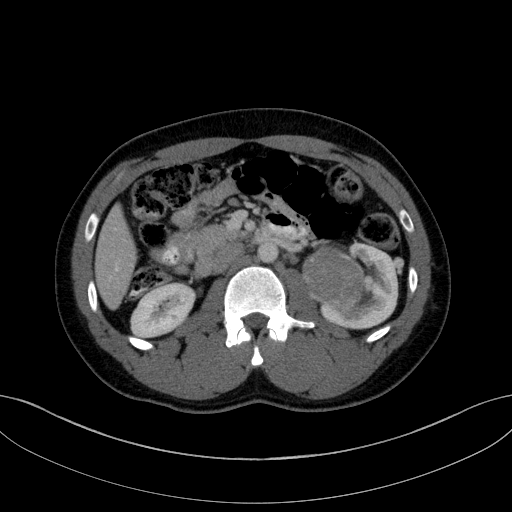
Picture 1: Venous-phase CT, axial slice, soft-tissue window (W 450, L 110), mean of 3 thin slices.
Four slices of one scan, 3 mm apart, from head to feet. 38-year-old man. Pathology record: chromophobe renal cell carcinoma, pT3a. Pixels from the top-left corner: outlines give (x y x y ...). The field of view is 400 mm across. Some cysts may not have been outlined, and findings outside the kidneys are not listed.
Right kidney: 59 × 35 mm, averaging 175 HU; outline (174 282 183 283 193 289 195 296 193 304 184 321 173 330 153 337 141 337 133 334 131 316 138 301 156 287). Left renal mass: 54 × 46 mm, mean 85 HU; outline (322 246 337 247 357 261 362 269 363 289 357 302 348 309 337 309 309 295 301 274 302 263 308 254). Left kidney: outline (355 242 390 254 396 268 398 284 396 306 392 314 382 323 362 329 348 328 328 321 321 313 318 301 344 311 353 307 364 288 363 269 344 251).
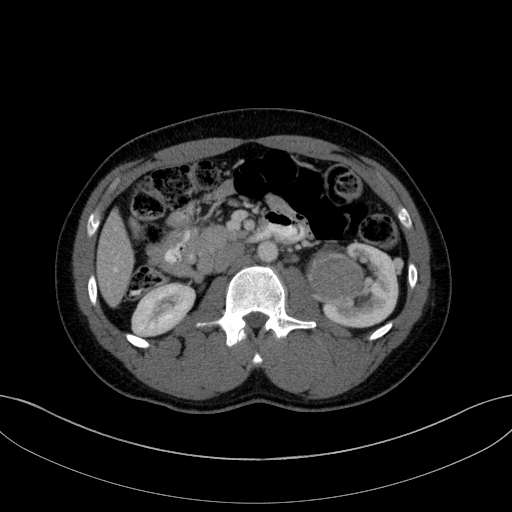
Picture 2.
The right kidney is seen (58 × 34 mm, averaging 185 HU); outline (172 282 179 282 193 289 195 294 193 304 180 323 153 336 142 336 133 332 131 322 133 312 139 300 148 292). The picture shows a left renal mass, 48 × 44 mm, about 85 HU; outline (324 247 345 253 363 271 360 293 344 305 315 299 305 275 306 264 312 255). The left kidney is seen; outline (354 242 387 252 396 268 398 294 395 308 383 321 366 327 350 327 330 320 325 316 320 301 344 306 361 292 364 271 343 251).
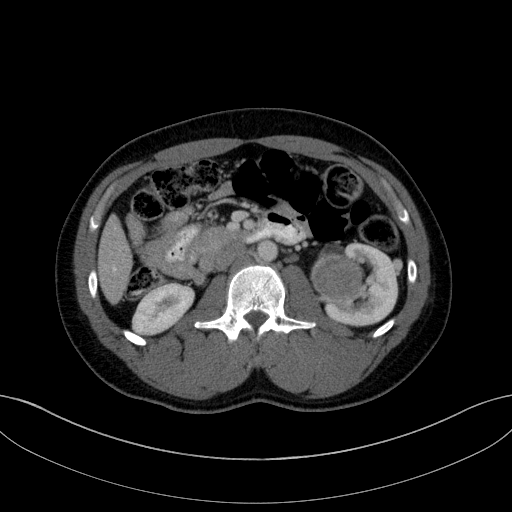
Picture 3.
The picture shows the right kidney, 57 × 32 mm, mean 185 HU; outline (172 282 193 289 194 299 177 323 152 335 133 331 133 314 139 301 151 290). The picture shows a left renal mass, 45 × 41 mm, mean 80 HU; outline (325 248 342 253 362 270 360 288 348 300 341 302 323 301 314 289 310 277 311 268 319 253). The left kidney is seen; outline (354 242 369 245 391 257 396 270 398 289 392 312 377 323 361 326 332 320 325 313 324 303 348 301 360 288 363 274 361 267 339 252).
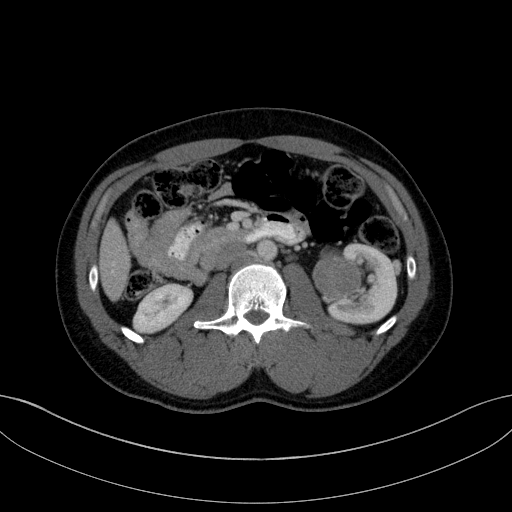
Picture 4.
Right kidney: 55 × 30 mm, about 190 HU; outline (168 283 177 283 192 290 191 303 173 323 153 333 143 333 133 329 133 317 137 306 152 290). Left renal mass: 42 mm in long axis, mean 80 HU; outline (331 250 338 252 360 270 360 286 349 298 325 301 315 286 312 273 323 252). The left kidney is seen; outline (350 243 369 245 384 252 393 261 396 271 395 303 384 318 373 323 346 323 332 318 327 311 325 302 347 299 361 286 360 269 339 252).